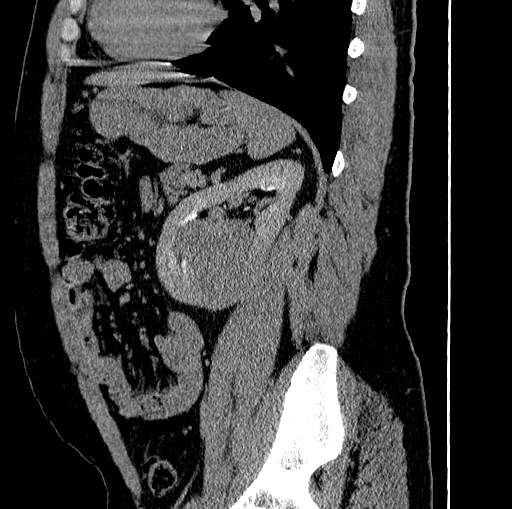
Contrast-enhanced CT (delayed phase), sagittal reformat, soft-tissue window (W 300, L 70).
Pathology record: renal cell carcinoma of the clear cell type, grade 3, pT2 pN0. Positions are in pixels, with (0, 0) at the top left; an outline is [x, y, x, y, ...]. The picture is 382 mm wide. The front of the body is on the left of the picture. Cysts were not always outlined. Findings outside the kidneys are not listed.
Mass in the left kidney: 76 × 72 mm, about 60 HU; outline [189, 219, 241, 219, 269, 244, 259, 277, 243, 298, 222, 309, 209, 310, 189, 304, 183, 295, 179, 259, 172, 249, 177, 229]. The picture shows the left kidney, about 80 HU; outline [291, 159, 300, 162, 304, 169, 303, 182, 290, 210, 289, 218, 286, 219, 270, 244, 256, 233, 252, 224, 243, 222, 242, 219, 251, 217, 250, 209, 243, 211, 242, 204, 227, 210, 227, 218, 206, 218, 207, 210, 203, 209, 198, 218, 189, 218, 180, 225, 174, 234, 172, 249, 178, 259, 178, 277, 186, 303, 180, 302, 171, 297, 158, 276, 156, 249, 165, 220, 181, 199, 191, 193, 214, 183, 227, 181, 267, 162].